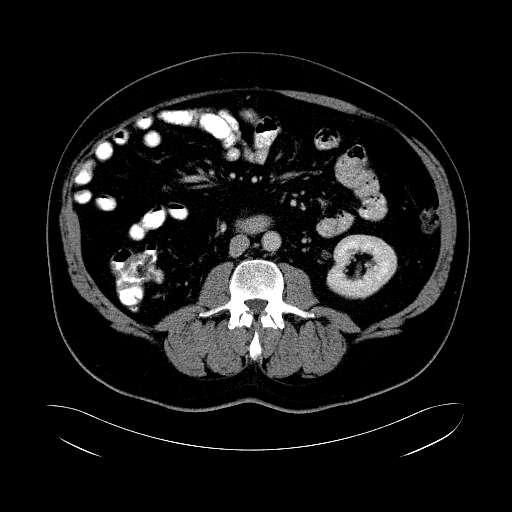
Picture 1: Axial slice of a venous-phase CT, soft-tissue window.
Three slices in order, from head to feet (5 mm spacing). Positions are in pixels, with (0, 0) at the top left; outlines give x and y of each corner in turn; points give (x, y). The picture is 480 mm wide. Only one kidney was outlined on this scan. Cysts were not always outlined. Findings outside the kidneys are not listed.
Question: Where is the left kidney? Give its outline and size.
Answer: <outline>353 234 381 238 393 248 397 258 396 269 388 281 375 292 362 298 342 296 330 289 326 283 328 271 334 265 335 246 342 238</outline>, 7.1 × 6.0 cm.
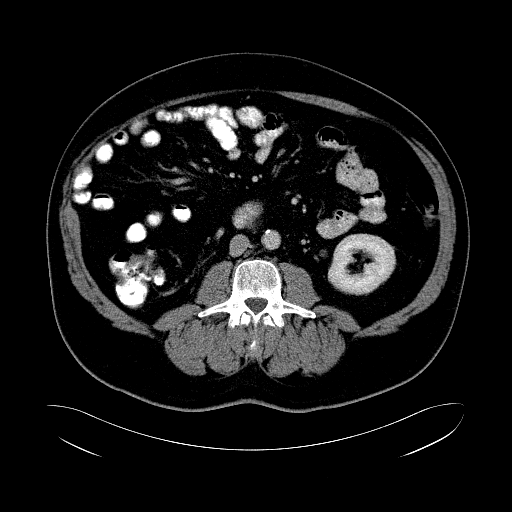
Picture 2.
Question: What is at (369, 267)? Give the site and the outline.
Answer: Left kidney, 6.9 cm in long axis; <outline>350 234 372 234 393 247 395 264 392 272 369 293 345 293 334 288 327 277 335 247</outline>.
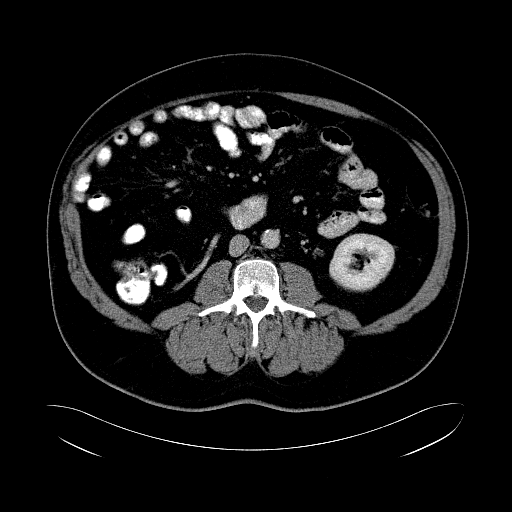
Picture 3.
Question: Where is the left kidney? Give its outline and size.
Answer: <outline>351 234 373 234 393 246 393 264 389 273 373 288 364 291 346 289 330 277 329 267 338 244</outline>, 6.6 cm in long axis.